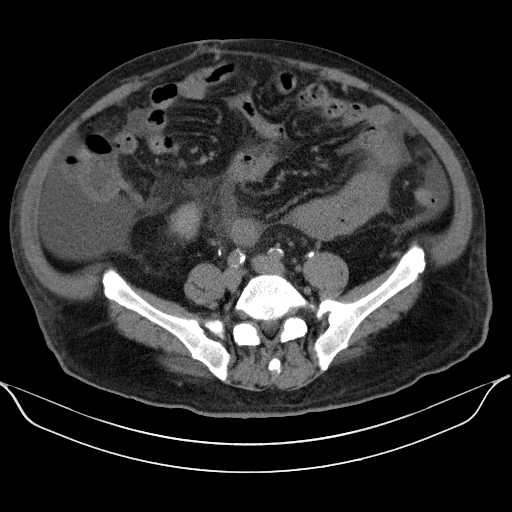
Picture 1: Axial slice of a contrast-enhanced CT (delayed phase), soft-tissue window (W 360, L 60).
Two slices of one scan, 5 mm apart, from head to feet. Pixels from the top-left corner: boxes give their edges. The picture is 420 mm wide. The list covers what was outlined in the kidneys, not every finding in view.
[{"finding": "right kidney", "details": "3.5 × 2.8 cm", "box": "(left=166, top=201, right=201, bottom=241)"}]
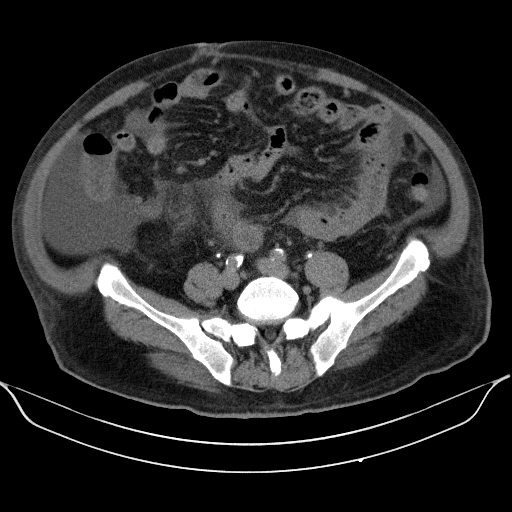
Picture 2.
[{"finding": "right kidney", "details": "1.0 × 0.6 cm", "box": "(left=177, top=222, right=187, bottom=229)"}]